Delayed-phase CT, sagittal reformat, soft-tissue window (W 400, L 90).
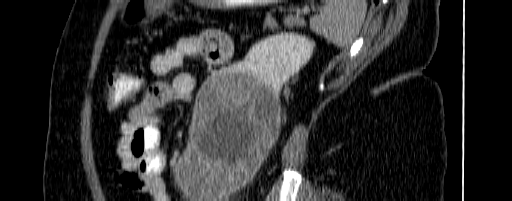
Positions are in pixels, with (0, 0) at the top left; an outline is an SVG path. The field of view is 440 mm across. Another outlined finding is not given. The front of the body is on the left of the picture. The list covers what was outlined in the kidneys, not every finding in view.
The picture shows the left kidney, mean 155 HU; outline M277 32H300L315 41L316 46L307 64L279 94L249 70L243 71L227 65L243 57L252 44Z.